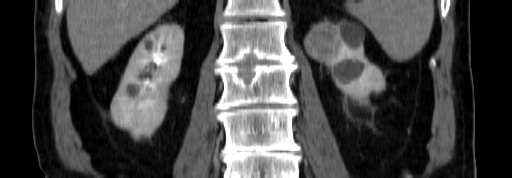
Coronal reformat of a contrast-enhanced CT, soft-tissue window (W 450, L 110).
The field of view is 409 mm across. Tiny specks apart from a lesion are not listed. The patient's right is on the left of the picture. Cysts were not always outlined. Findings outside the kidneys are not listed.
| Finding | Details |
|---|---|
| Cyst in the middle part of the right kidney | 12 × 11 mm, mean 25 HU |
| Right kidney | – |
| Edge of the cyst in the upper pole of the right kidney | 8 × 8 mm |
| Mass in the upper pole of the left kidney | 51 × 33 mm, averaging 60 HU |
| Cyst in the left kidney | 27 × 19 mm, about 25 HU |
| Left kidney | – |